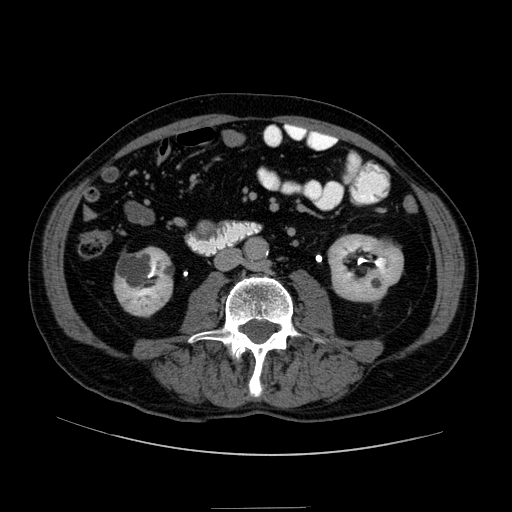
Picture 1: Axial slice of a contrast-enhanced CT, soft-tissue window (W 450, L 110).
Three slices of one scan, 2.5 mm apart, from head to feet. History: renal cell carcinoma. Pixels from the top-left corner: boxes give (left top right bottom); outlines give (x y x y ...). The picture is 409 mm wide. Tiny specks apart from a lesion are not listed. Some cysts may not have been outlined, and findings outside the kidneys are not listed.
- Cyst in the lower pole of the right kidney: 29 × 29 mm, about 15 HU; outline (121 254 133 254 139 257 143 254 146 254 149 256 149 270 142 284 137 286 131 286 126 283 124 278 120 277 117 274 116 269)
- Right kidney: mean 160 HU; outline (152 246 161 249 170 258 172 264 165 266 162 271 172 276 173 291 161 309 143 317 123 311 116 299 113 282 115 270 129 286 142 284 150 270 150 256 144 253 138 256 133 253)
- Left kidney: 64 × 60 mm, mean 165 HU; outline (348 234 361 234 380 239 384 248 392 243 397 244 404 258 399 281 376 302 352 301 338 296 331 288 328 250 335 239)
- Left renal cyst: 9 mm in long axis; box (371 278 380 288)
- Outer part of the cyst in the left kidney: 10 × 9 mm; box (381 237 392 247)
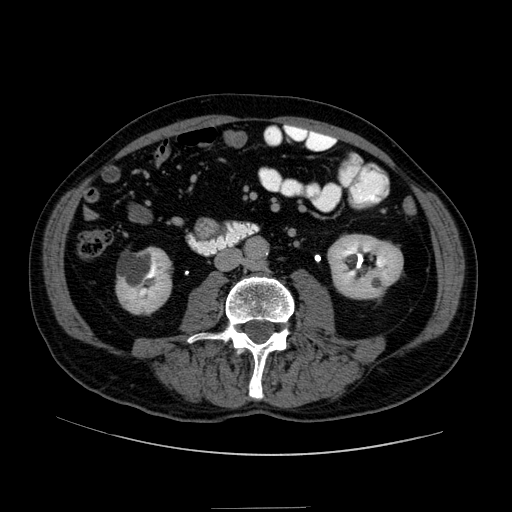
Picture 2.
- Cyst in the lower pole of the right kidney: 31 × 29 mm, averaging 10 HU; outline (126 251 137 255 149 254 149 269 141 284 134 286 127 284 124 278 117 274 116 272 117 262 120 255)
- Right kidney: mean 165 HU; outline (149 246 160 248 172 262 172 267 167 271 171 274 172 281 170 295 151 314 131 314 120 306 116 297 116 273 124 278 127 285 133 287 141 284 150 269 150 255 135 253)
- Left kidney: 63 mm in long axis; outline (343 235 368 235 390 241 399 248 403 256 402 274 398 280 388 287 382 297 375 299 352 299 337 292 333 285 327 253 331 244)
- Left renal cyst: 9 mm in long axis; box (371 277 380 287)
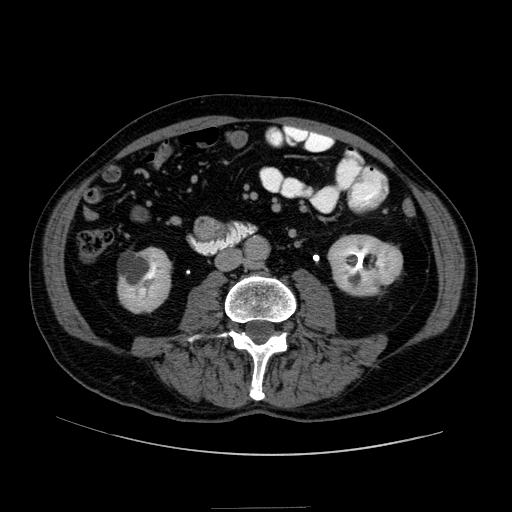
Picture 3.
- Cyst in the lower pole of the right kidney: 28 × 26 mm, about 10 HU; outline (129 250 145 257 149 267 145 276 137 284 128 284 124 277 118 274 117 263 120 254)
- Right kidney: 57 × 44 mm, about 165 HU; outline (147 247 160 248 172 263 168 296 152 312 134 314 119 302 116 292 117 275 124 277 128 285 138 284 150 266 145 257 134 252)
- Left kidney: 62 × 50 mm; outline (364 234 391 243 402 254 402 272 398 279 381 287 379 294 374 296 359 297 346 294 332 279 327 257 336 240 346 235)